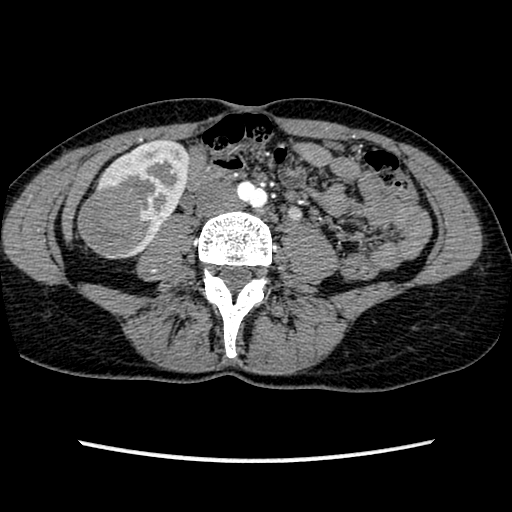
Picture 1: Arterial-phase CT, axial slice, soft-tissue window (W 350, L 50).
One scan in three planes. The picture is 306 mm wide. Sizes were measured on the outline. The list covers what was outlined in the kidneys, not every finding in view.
The picture shows a tumor in the lower pole of the right kidney, 4.5 cm in long axis, averaging 60 HU. The right kidney is seen.
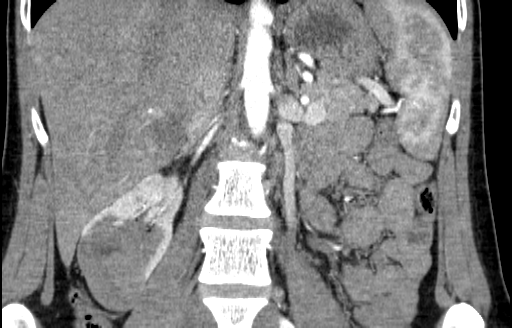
Picture 2: Coronal reformat of an arterial-phase CT, soft-tissue window (W 350, L 50).
A tumor in the lower pole of the right kidney is seen (5.7 × 4.3 cm, averaging 60 HU). The right kidney is seen.
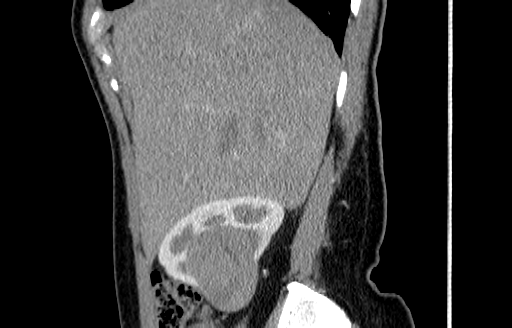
Picture 3: Sagittal reformat of an arterial-phase CT, soft-tissue window (W 350, L 50).
Right kidney. Tumor in the lower pole of the right kidney: 5.5 × 4.2 cm, averaging 60 HU.
Whole tumor in the lower pole of the right kidney: 4.6 × 4.3 × 5.5 cm (long axis, short axis, height); volume about 51 mL. Pathologic stage pT1b, which fits its size.
The tumor in the lower pole of the right kidney proved to be papillary renal cell carcinoma.